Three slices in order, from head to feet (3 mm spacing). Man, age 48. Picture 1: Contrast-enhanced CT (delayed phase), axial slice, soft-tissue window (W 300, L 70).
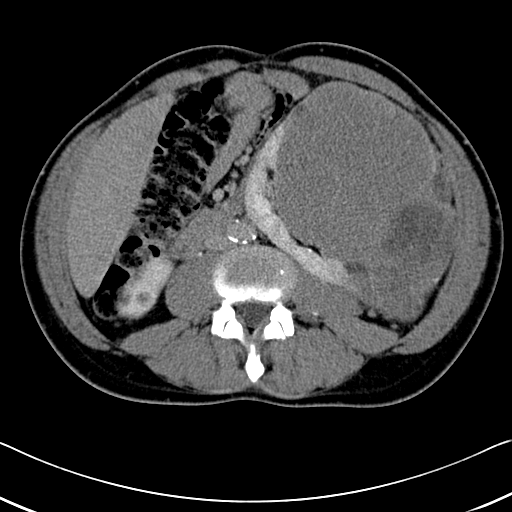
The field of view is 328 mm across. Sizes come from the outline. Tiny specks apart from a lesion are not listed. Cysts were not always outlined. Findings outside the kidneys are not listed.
FINDINGS:
1. The picture shows the right kidney, mean 105 HU.
2. Left kidney: about 125 HU.
3. Left renal mass: 163 mm in long axis, averaging 50 HU.
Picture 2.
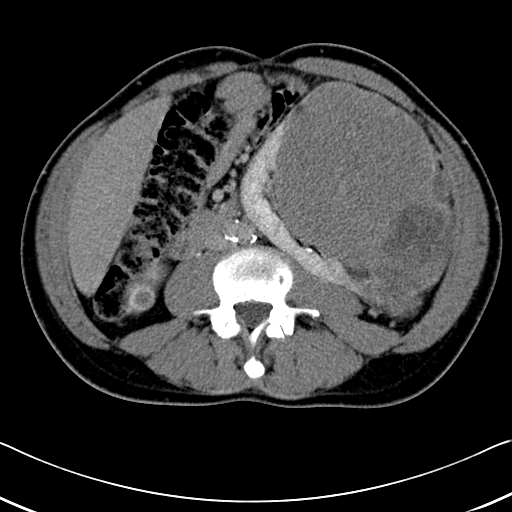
FINDINGS:
1. The right kidney is seen (about 65 HU).
2. The picture shows the left kidney, mean 125 HU.
3. The picture shows a left renal mass, 160 × 110 mm, mean 55 HU.
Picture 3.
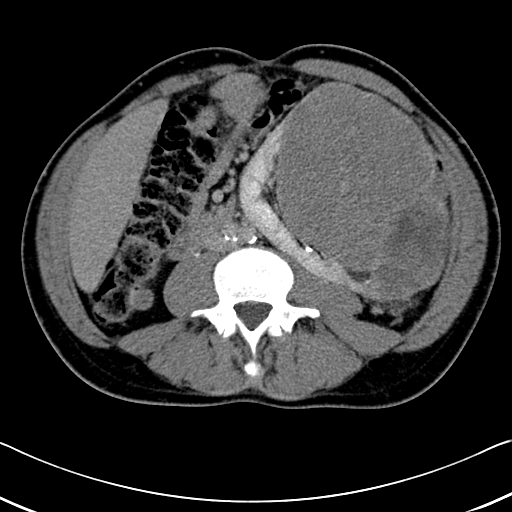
FINDINGS:
1. The right kidney is seen.
2. The left kidney is seen (mean 125 HU).
3. A left renal mass is seen (155 × 109 mm, averaging 55 HU).
IMPRESSION: Tissue diagnosis of the left renal mass: papillary RCC.